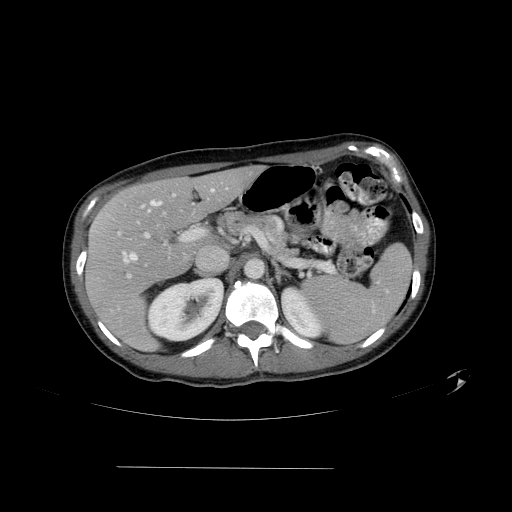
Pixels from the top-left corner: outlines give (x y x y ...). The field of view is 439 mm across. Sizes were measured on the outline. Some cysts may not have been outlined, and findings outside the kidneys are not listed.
The right kidney is seen (74 × 49 mm); outline (204 278 217 278 222 282 223 294 218 314 205 331 179 341 159 337 151 332 148 310 152 299 160 291 176 283). The picture shows the left kidney, 51 × 23 mm, mean 205 HU; outline (295 287 299 290 321 325 321 336 315 338 304 336 290 325 283 314 281 302 284 288).
Venous-phase CT, axial slice, soft-tissue window (W 400, L 90).